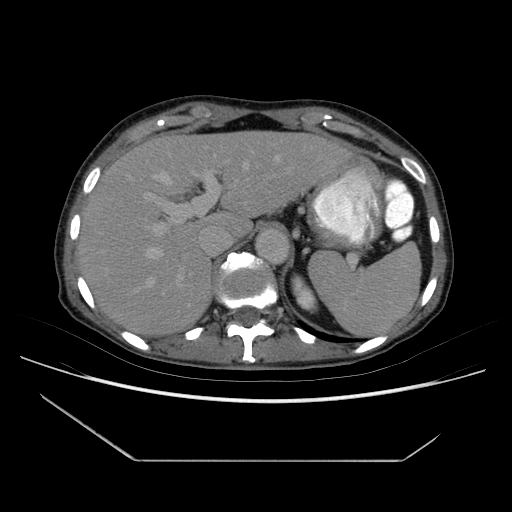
Picture 1: Axial slice of a contrast-enhanced CT, soft-tissue window (W 450, L 110).
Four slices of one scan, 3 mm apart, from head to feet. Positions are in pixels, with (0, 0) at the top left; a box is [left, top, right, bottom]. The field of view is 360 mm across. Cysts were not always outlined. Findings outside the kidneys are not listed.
FINDINGS: The left kidney is seen (29 × 13 mm, about 140 HU); box [291, 275, 317, 310].
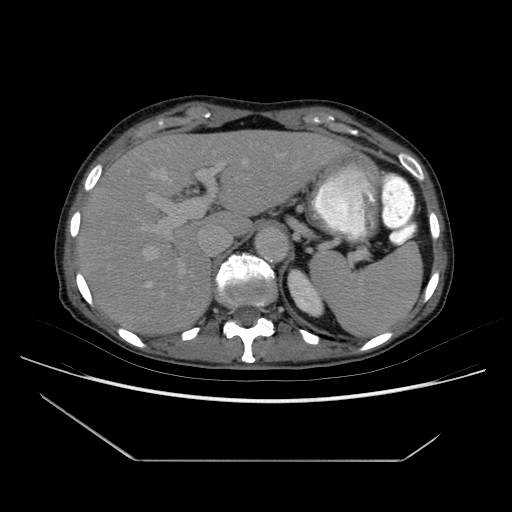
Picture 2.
FINDINGS: The left kidney is seen (38 mm in long axis, about 180 HU); box [288, 269, 323, 316].
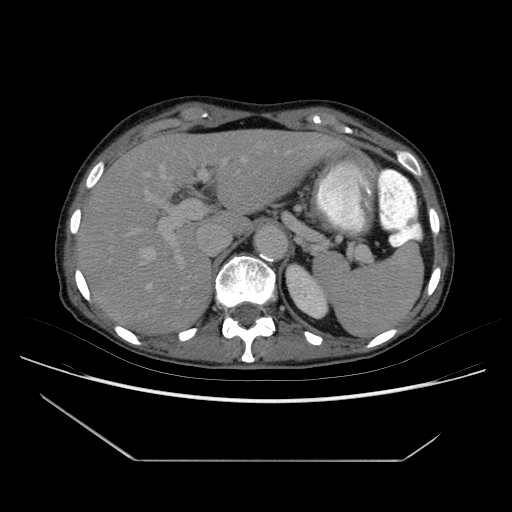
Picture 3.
FINDINGS: The picture shows the left kidney, 44 × 22 mm, about 180 HU; box [286, 263, 327, 318].
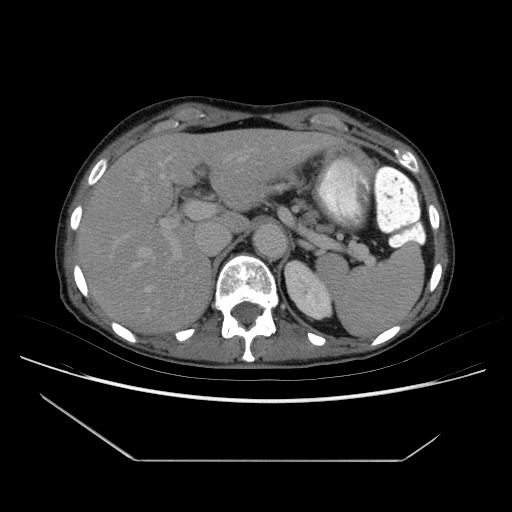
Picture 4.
FINDINGS: Left kidney: 48 × 25 mm, mean 185 HU; box [284, 260, 332, 319].